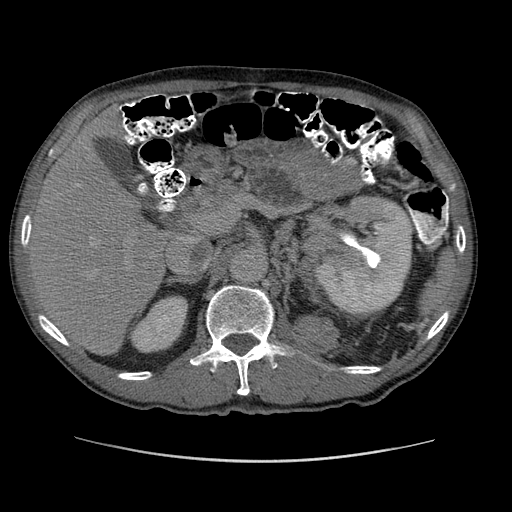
Picture 1: Contrast-enhanced CT (delayed phase), axial slice, soft-tissue window.
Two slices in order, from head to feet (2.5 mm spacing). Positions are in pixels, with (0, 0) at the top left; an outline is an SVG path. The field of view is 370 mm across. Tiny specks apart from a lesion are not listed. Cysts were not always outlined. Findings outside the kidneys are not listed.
The picture shows the right kidney, 5.1 cm in long axis; outline M169 296L184 297L188 305L185 323L179 337L170 347L153 352H141L132 346L133 329L155 302Z. Edge of the tumor in the left kidney: 3.1 cm in long axis; outline M318 231H321L324 233L328 239L324 250L313 272L303 269L305 268L303 262L304 261L307 255L302 247V245L307 237L314 234Z. The picture shows the left kidney, 8.8 × 7.5 cm; outline M362 195L383 197L399 203L410 222L412 253L410 270L402 291L389 305L371 312H349L340 309L330 302L315 278L314 270L329 240L324 233L319 230L318 224L325 218L327 209L334 205H345L351 199Z.
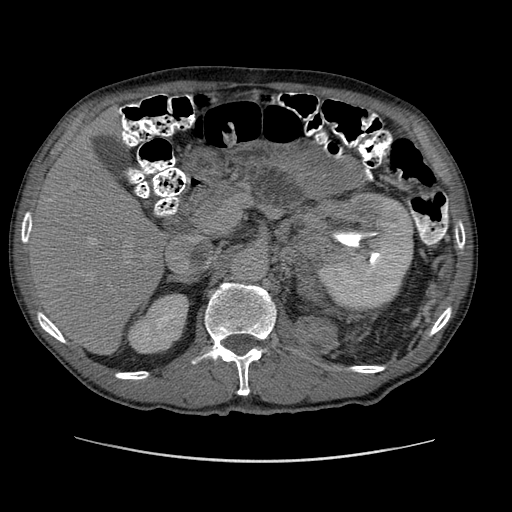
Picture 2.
The picture shows the right kidney, 5.5 × 3.3 cm; outline M179 293L185 295L189 306L186 323L180 339L168 350L146 354L134 351L130 346L127 336L129 327L138 315L144 312L156 299L164 295Z. The outer part of the tumor in the left kidney is seen (5.9 × 2.1 cm); outline M306 220H320L328 224L324 233L326 242L323 257L315 274L320 297L315 301L305 299L298 290V235L305 226Z. The left kidney is seen (8.7 × 7.8 cm); outline M360 192H374L398 200L406 209L413 229L411 263L398 293L390 301L362 309L341 305L331 298L318 275L327 242L325 232L329 225L322 220L319 207L326 201L345 199Z.